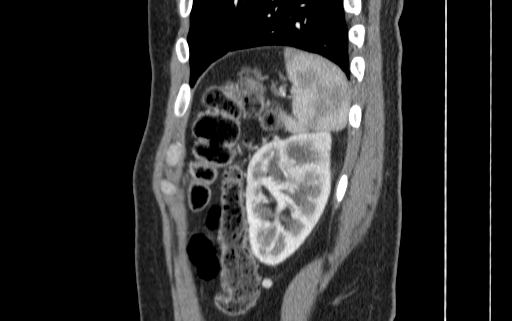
Sagittal reformat of an arterial-phase CT, soft-tissue window.
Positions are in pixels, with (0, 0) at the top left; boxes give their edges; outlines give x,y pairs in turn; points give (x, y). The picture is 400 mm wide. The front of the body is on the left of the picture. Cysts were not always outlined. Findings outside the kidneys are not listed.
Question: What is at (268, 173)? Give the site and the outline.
Answer: Left kidney, 115 × 69 mm; outline (309,132,330,133,331,182,323,213,291,256,279,264,263,264,256,260,251,250,245,204,246,175,252,155,263,143,273,138).
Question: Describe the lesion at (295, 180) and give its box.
Answer: Outer part of the left renal mass, 8 mm in long axis; box (left=292, top=175, right=302, bottom=183).